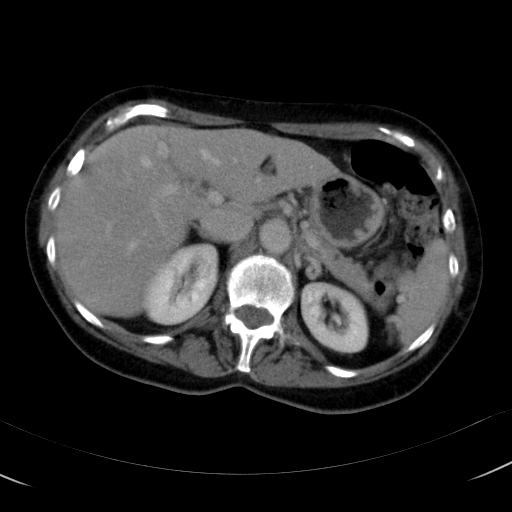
Picture 1: Contrast-enhanced CT (venous phase), axial slice, soft-tissue window.
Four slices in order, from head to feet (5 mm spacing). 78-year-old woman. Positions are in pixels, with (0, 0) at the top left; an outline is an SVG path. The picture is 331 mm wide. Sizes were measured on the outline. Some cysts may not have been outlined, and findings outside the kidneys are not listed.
FINDINGS:
1. The picture shows the right kidney, 6.3 cm in long axis; outline M204 242L214 246L218 255V277L207 303L193 316L178 324L163 325L147 318L144 308L145 291L162 263L184 246Z.
2. The left kidney is seen (5.6 × 3.9 cm); outline M306 283H331L352 292L360 299L367 315L368 338L366 346L359 352H336L321 345L313 338L300 310V292Z.
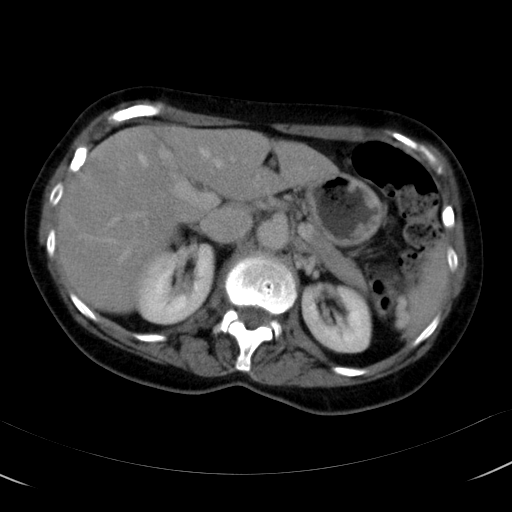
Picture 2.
FINDINGS:
1. Right kidney: 6.5 × 4.2 cm; outline M192 242L209 244L215 254L214 279L203 304L185 319L173 324H155L140 317L137 311V290L150 263L168 249Z.
2. The left kidney is seen (5.7 cm in long axis); outline M317 283L344 285L367 299L371 315V338L367 349L356 353L335 352L313 338L302 313V295L306 286Z.
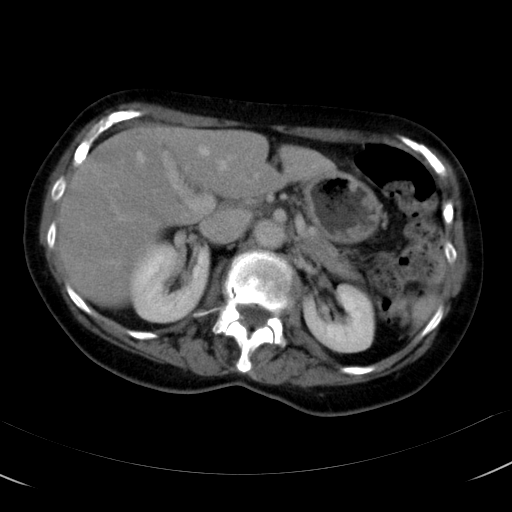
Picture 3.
FINDINGS:
1. The right kidney is seen (6.4 cm in long axis); outline M164 241L175 245L196 242L207 245L210 253L208 282L195 309L186 317L171 323H151L138 317L131 304L130 277L132 269L148 249Z.
2. Left kidney: 5.3 × 4.4 cm; outline M341 283L352 284L366 292L375 314L374 338L370 347L359 352L341 353L321 343L314 337L304 319L303 303L305 296L317 292L320 296L332 297L327 288L331 286L334 288Z.
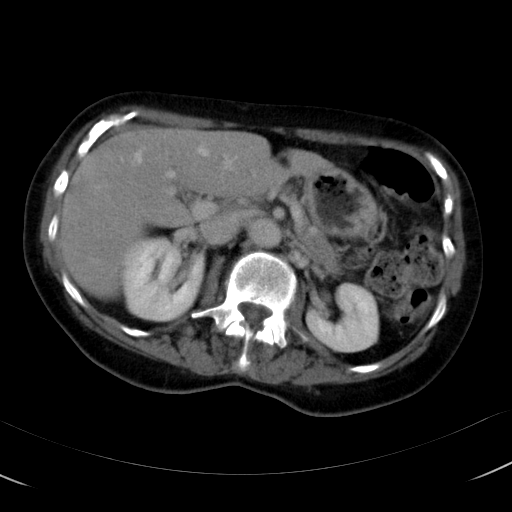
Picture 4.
FINDINGS:
1. The right kidney is seen (6.2 × 5.7 cm); outline M165 237L203 252L204 274L200 291L193 305L180 317L167 321H152L133 316L125 309L122 260L126 249L134 242Z.
2. The picture shows the left kidney, 5.1 cm in long axis; outline M344 282L363 286L374 296L377 306V341L358 352H336L314 338L306 325L307 307L313 300L325 292L333 295L336 286Z.